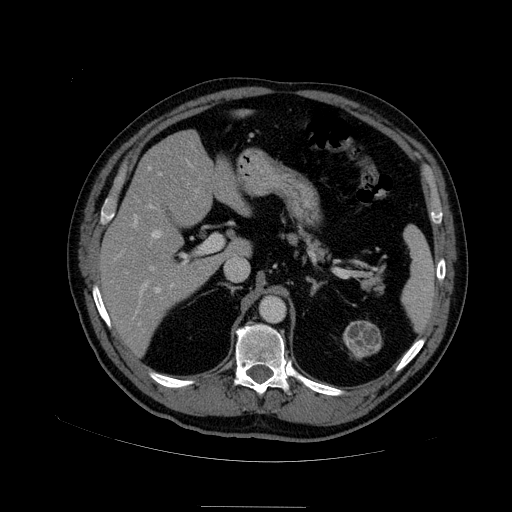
Picture 1: Axial slice of a contrast-enhanced CT, soft-tissue window.
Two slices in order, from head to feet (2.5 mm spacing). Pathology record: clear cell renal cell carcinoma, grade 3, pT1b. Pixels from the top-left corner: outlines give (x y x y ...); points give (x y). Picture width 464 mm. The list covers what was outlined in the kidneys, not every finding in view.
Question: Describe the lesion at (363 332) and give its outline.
Answer: Left renal mass, 37 mm in long axis; outline (356 319 362 319 376 325 379 329 382 343 377 352 358 359 353 357 344 343 343 335 349 322).
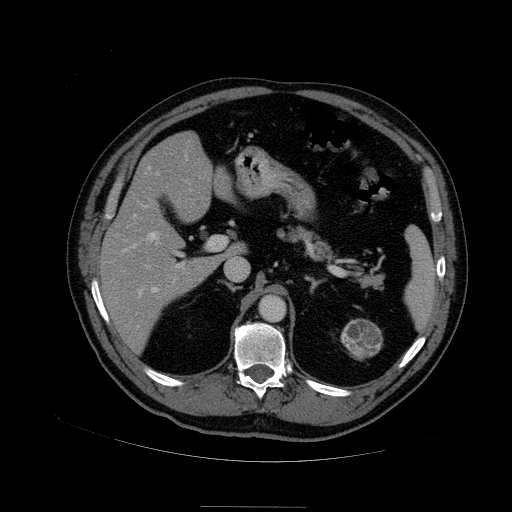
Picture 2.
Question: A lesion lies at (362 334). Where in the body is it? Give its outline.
Answer: Left renal mass, 40 × 38 mm; outline (354 318 369 320 376 324 381 330 382 344 381 348 374 355 365 358 362 360 352 358 340 339 340 335 345 325).